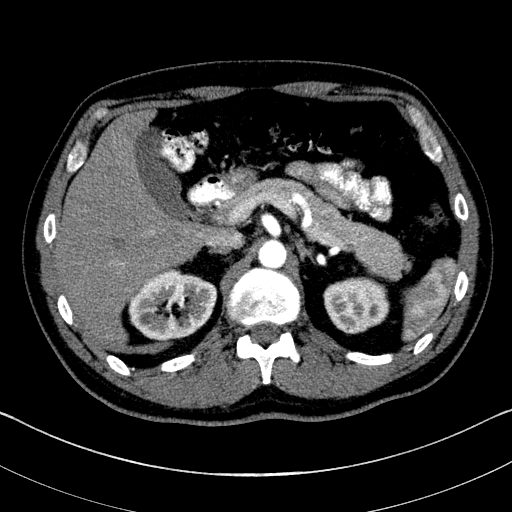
Contrast-enhanced CT (arterial phase), axial slice, soft-tissue window.
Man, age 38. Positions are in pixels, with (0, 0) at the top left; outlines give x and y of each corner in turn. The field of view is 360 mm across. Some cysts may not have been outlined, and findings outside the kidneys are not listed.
- Right kidney: 65 × 48 mm; <outline>177 270 182 274 202 278 214 286 217 297 210 316 194 333 187 336 170 339 150 338 136 329 130 321 128 308 131 298 147 279 162 272</outline>
- Left kidney: 48 × 42 mm; <outline>353 277 365 277 383 285 388 302 387 314 382 322 362 332 348 333 340 330 327 313 323 294 332 284</outline>